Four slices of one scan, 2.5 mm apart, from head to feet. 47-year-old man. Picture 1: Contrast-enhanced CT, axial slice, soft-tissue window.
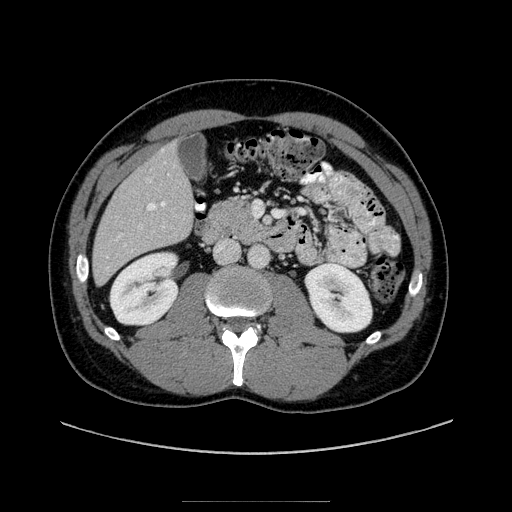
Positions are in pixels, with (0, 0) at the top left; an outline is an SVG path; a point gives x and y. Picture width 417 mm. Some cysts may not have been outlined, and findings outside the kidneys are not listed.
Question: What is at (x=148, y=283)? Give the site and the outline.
Answer: Right kidney, 73 × 50 mm; outline M168 251L176 254L178 260L175 280L178 292L165 314L157 320L142 325H127L116 320L110 304V293L117 274L131 262L148 254Z.
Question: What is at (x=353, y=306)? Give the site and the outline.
Answer: Left kidney, 66 × 47 mm; outline M324 263H334L359 277L366 289L372 309L371 320L366 328L342 332L332 330L322 323L311 306L305 285V277L309 270Z.
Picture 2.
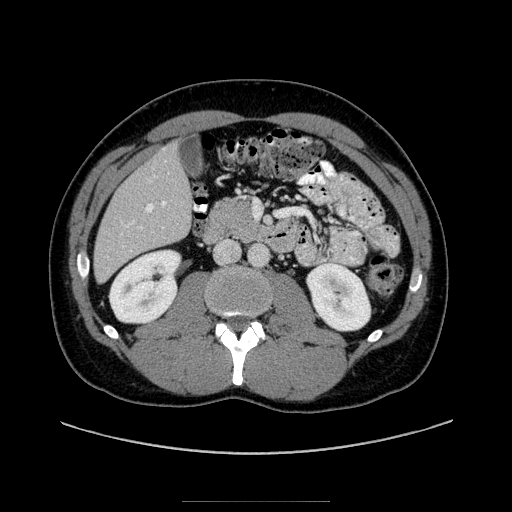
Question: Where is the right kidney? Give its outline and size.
Answer: Outline M160 250L178 251L180 264L176 275L177 290L168 308L157 319L143 323L117 320L109 299L111 284L116 274L127 264L146 253Z, 74 mm in long axis.
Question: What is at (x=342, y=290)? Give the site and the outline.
Answer: Left kidney, 62 mm in long axis; outline M325 263H333L344 266L360 278L370 307L369 319L363 327L352 331H341L331 328L321 319L313 305L306 280L313 268Z.
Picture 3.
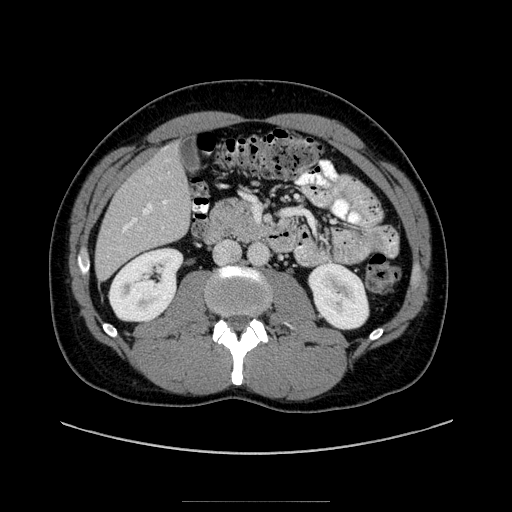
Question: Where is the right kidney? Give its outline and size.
Answer: Outline M169 248L180 251L182 261L176 274V289L168 307L151 320L118 319L111 308L109 292L112 280L123 265L148 251Z, 74 × 50 mm.
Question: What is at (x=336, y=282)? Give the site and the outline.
Answer: Left kidney, 61 × 44 mm; outline M327 263L339 264L360 279L368 306V316L363 324L353 329H341L321 316L314 303L308 280L309 273L317 266Z.
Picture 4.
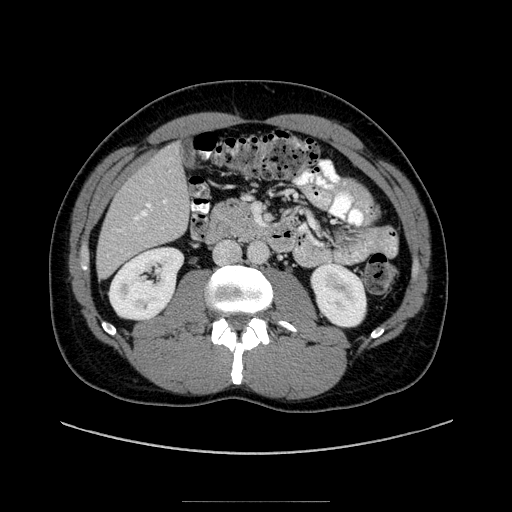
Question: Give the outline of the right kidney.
Answer: Outline M160 247H170L181 251L183 262L176 276L174 291L165 308L143 320L125 319L116 314L108 294L114 275L125 262L142 252Z, 73 × 48 mm.
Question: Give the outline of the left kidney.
Answer: Outline M321 265H340L360 279L366 297V313L359 324L350 327L332 323L321 313L310 278Z, 57 × 41 mm.